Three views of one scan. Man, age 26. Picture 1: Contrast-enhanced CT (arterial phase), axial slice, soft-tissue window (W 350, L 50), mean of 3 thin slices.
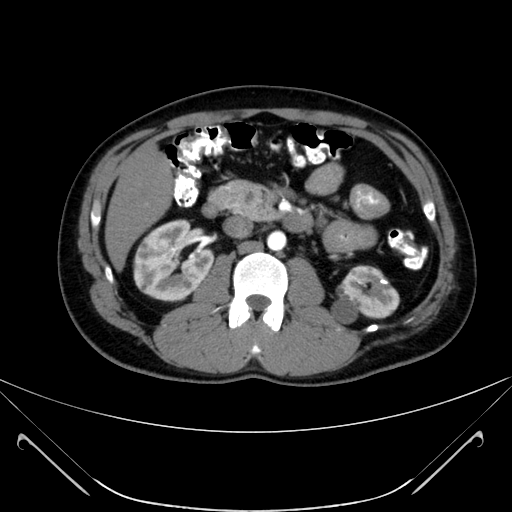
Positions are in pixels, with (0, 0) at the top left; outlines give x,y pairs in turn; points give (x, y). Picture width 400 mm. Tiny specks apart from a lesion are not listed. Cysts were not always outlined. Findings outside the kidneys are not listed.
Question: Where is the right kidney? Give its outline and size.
Answer: Outline (185,220,213,253,213,262,203,281,185,299,174,301,155,299,143,293,135,284,135,252,140,244,141,247,146,248,146,243,141,242,152,229,171,221), 66 mm in long axis.
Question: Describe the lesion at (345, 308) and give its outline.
Answer: Left renal cyst, 29 × 24 mm, about 15 HU; outline (337,288,343,288,344,294,347,295,350,298,356,300,359,304,357,316,354,321,349,323,340,323,333,319,331,314,331,308,333,303,335,300,338,299,341,296,336,291).
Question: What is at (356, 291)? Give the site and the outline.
Answer: Left kidney, 50 mm in long axis; outline (364,265,379,269,396,290,398,302,396,310,382,318,371,318,359,312,358,302,344,294,343,288,337,287,351,268).
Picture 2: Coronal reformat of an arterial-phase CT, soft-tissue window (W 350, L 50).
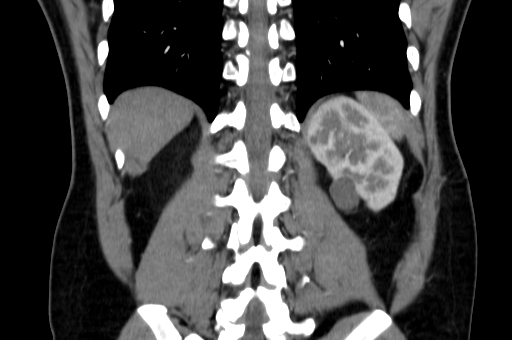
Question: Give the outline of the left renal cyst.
Answer: Outline (340,176,350,176,354,179,359,197,357,205,348,210,340,209,336,206,330,193,330,187,333,180), 28 × 21 mm, averaging 15 HU.
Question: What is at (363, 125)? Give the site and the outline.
Answer: Left kidney, 96 × 59 mm; outline (331,97,349,97,371,111,386,130,402,157,396,195,392,202,379,210,371,209,360,198,354,180,350,176,341,175,332,179,324,165,316,160,307,145,304,136,309,116).
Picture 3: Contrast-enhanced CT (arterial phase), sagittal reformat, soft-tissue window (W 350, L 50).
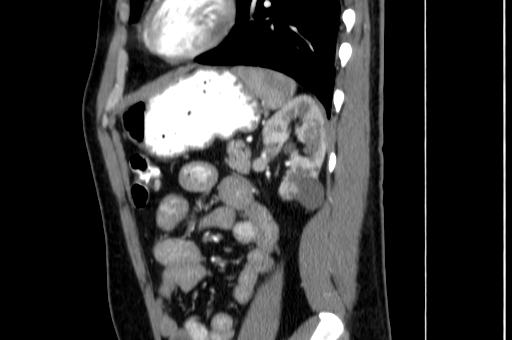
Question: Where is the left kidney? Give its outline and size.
Answer: Outline (310,96,323,112,323,161,320,169,317,165,313,167,314,170,319,171,317,178,300,176,296,191,288,193,294,198,283,198,278,189,287,169,284,161,288,155,281,150,269,159,262,156,262,129,267,119,294,97), 83 × 51 mm.
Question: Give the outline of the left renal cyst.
Answer: Outline (300,176,312,176,317,178,322,185,323,202,321,206,315,208,313,210,307,209,301,205,298,199,289,195,290,192,294,193,296,192,297,182), 29 mm in long axis, averaging 15 HU.
Over the whole scan the left renal cyst measures 29 × 24 mm across and 28 mm from top to bottom, about 7.2 mL.